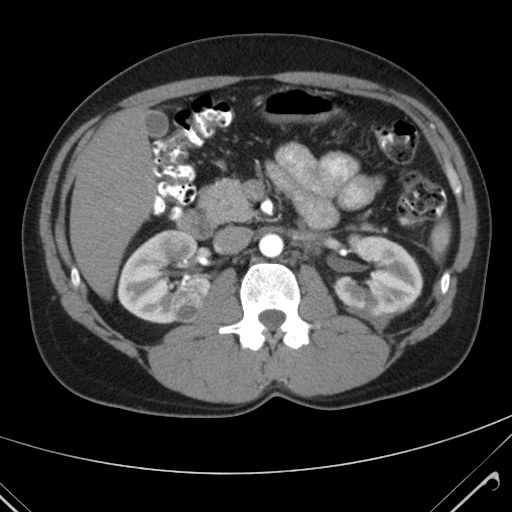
Contrast-enhanced CT (arterial phase), axial slice, soft-tissue window (W 400, L 40), mean of 3 thin slices.
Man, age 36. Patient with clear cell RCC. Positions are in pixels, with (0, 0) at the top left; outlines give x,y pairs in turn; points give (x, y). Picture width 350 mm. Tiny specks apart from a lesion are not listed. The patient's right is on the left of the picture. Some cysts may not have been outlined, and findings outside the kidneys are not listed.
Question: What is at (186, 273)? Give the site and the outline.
Answer: Right kidney; outline (161,231,182,231,196,242,202,272,209,279,209,290,204,298,193,287,174,293,171,309,177,320,170,323,150,322,128,312,117,294,124,264,135,249).
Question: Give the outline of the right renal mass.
Answer: Outline (170,234,179,235,184,237,189,246,189,252,182,259,170,260,160,248,160,242,162,238), 21 mm in long axis, mean 70 HU.
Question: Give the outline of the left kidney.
Answer: Outline (351,236,385,238,401,246,413,258,421,276,421,288,414,303,404,311,374,316,347,305,338,297,335,284,341,276,349,276,365,288,376,268,373,262,353,251,349,241), 63 × 56 mm.